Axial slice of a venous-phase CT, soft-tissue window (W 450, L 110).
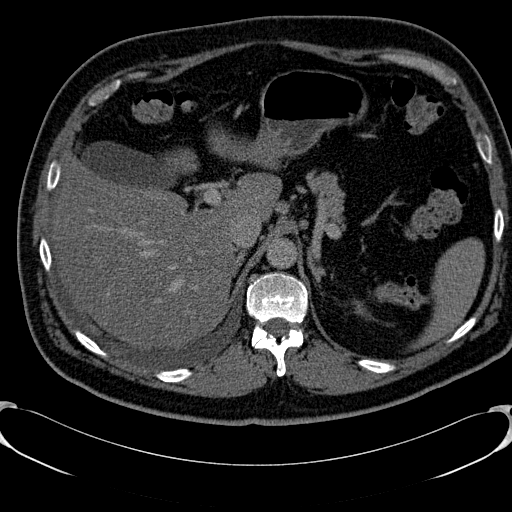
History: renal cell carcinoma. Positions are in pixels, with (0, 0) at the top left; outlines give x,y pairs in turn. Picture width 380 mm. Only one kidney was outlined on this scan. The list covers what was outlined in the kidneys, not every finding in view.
- Left kidney: mean 45 HU; outline (354,301,359,301,362,302,369,316,356,313,355,311)